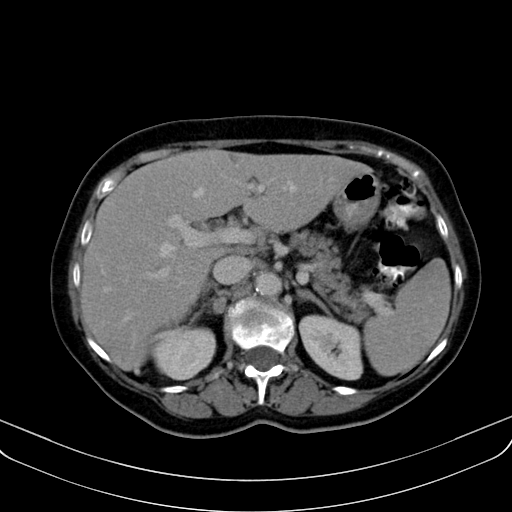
Picture 1: Axial slice of a contrast-enhanced CT (venous phase), soft-tissue window (W 400, L 90).
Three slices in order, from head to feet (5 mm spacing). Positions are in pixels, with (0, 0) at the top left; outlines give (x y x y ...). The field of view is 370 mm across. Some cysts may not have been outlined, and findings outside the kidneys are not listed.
- Right kidney: 4.9 cm in long axis, about 145 HU; outline (185 325 210 328 214 334 216 346 207 367 184 380 175 380 158 372 152 352 158 332)
- Left kidney: 5.9 × 3.8 cm, mean 145 HU; outline (313 314 322 315 350 325 358 330 362 371 358 379 347 380 331 375 311 359 303 345 299 324 303 317)
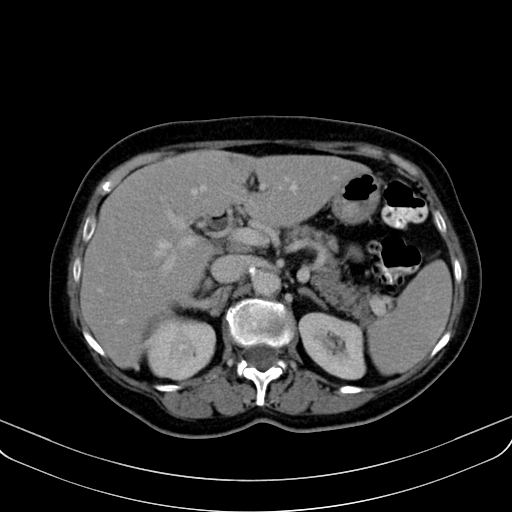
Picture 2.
- Right kidney: 5.5 × 4.6 cm, averaging 145 HU; outline (174 317 209 324 214 330 216 339 214 352 209 363 194 375 180 380 154 375 148 366 144 346 145 339 160 322)
- Left kidney: 6.2 × 4.0 cm, averaging 135 HU; outline (321 312 360 327 365 366 361 378 340 378 326 372 310 358 299 330 303 315)
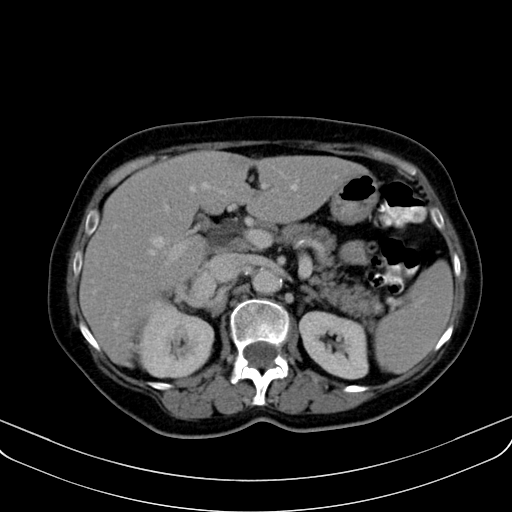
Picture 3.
- Right kidney: 6.0 × 5.7 cm, averaging 140 HU; outline (157 303 169 303 207 321 213 329 214 338 208 359 196 371 187 376 158 378 144 371 138 363 137 347 140 333)
- Left kidney: 6.3 × 4.1 cm, mean 140 HU; outline (323 311 354 321 363 327 367 361 365 376 354 379 339 377 326 371 308 355 299 328 304 313)